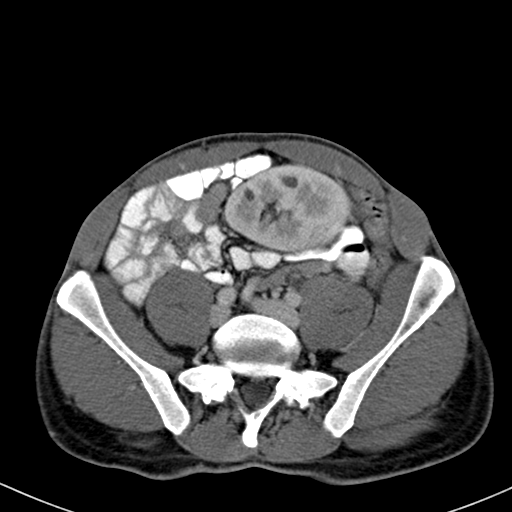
TECHNIQUE: Contrast-enhanced CT, axial slice, soft-tissue window (W 450, L 110).
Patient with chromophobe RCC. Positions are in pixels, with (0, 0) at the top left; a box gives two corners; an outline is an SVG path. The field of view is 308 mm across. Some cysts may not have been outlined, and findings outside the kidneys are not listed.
FINDINGS:
1. A renal cyst is seen (8 × 6 mm); box x1=244 y1=188 x2=253 y2=200.
2. Left kidney: 77 mm in long axis; outline M282 164H297L326 174L342 184L350 202V211L331 241L295 251H279L245 237L228 225L224 217V207L234 189L258 174Z.
3. A left renal cyst is seen (10 mm in long axis); outline M283 177L297 178V186L290 187L284 185L282 180Z.